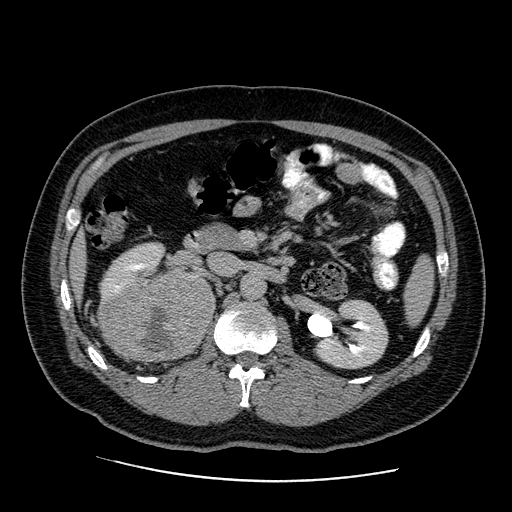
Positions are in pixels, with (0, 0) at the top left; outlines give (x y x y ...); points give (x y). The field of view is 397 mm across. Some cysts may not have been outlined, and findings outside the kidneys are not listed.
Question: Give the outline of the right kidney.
Answer: Outline (142 243 162 243 166 252 174 255 187 270 193 272 173 268 145 278 133 278 101 298 99 284 112 260), about 120 HU.
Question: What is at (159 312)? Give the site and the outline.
Answer: Region outlined for the tumor in the right kidney; outline (173 269 195 273 207 281 215 298 215 309 203 338 191 354 173 360 143 363 125 360 104 343 96 317 100 302 124 282).
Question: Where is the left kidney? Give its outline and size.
Answer: Outline (350 300 365 301 372 305 382 319 388 337 382 356 372 364 357 369 334 367 320 360 313 351 319 335 327 323 329 314 337 311 342 302), 60 × 54 mm.
Tissue diagnosis of the tumor in the right kidney: clear cell renal cell carcinoma.
Contrast-enhanced CT (delayed phase), axial slice, soft-tissue window (W 360, L 60).